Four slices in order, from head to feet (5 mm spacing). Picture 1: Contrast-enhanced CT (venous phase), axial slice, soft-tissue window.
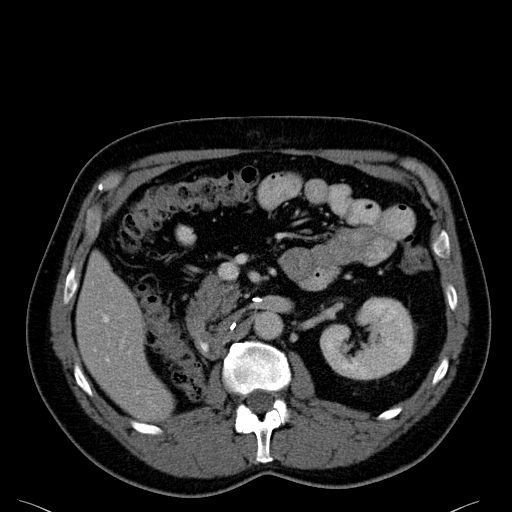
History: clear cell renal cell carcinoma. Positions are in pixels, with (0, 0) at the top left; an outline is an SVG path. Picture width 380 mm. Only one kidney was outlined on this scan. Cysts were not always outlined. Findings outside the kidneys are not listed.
FINDINGS: Left kidney: 72 × 59 mm; outline M371 297H387L399 301L407 310L414 330L412 350L407 363L397 370L369 380L349 378L334 372L319 346L322 330L332 323L346 324L351 331L349 342L354 343L349 352L353 355L360 348V342H367L370 333L355 320L363 302Z.
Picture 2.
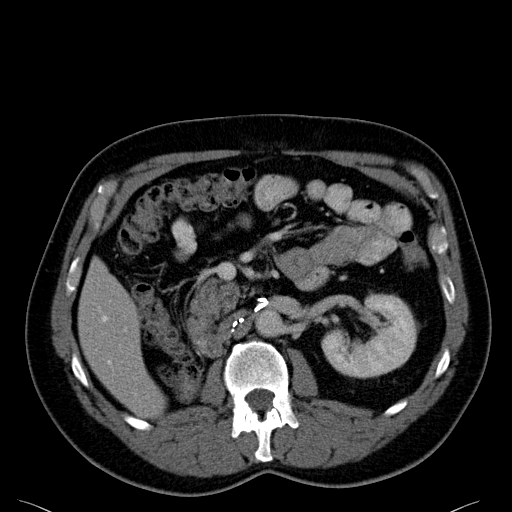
FINDINGS: The picture shows the left kidney, 73 × 60 mm; outline M370 293L393 294L408 306L416 325L415 344L408 360L391 371L366 378L345 375L335 370L321 348L325 332L339 323L348 331L351 340L357 338L367 341L372 328L358 318L354 308L363 303Z.
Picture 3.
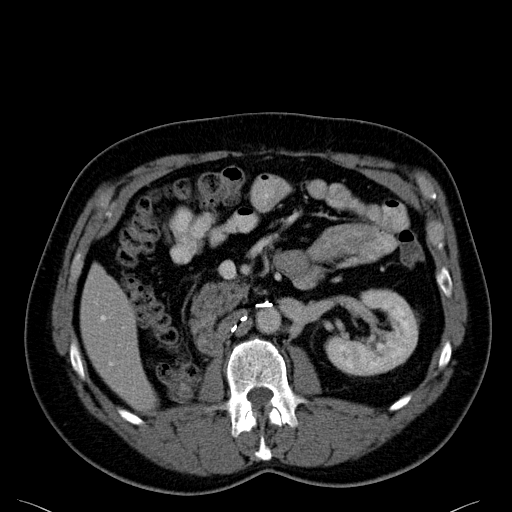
FINDINGS: The left kidney is seen (73 × 58 mm); outline M371 289L395 292L408 303L417 323L416 345L407 360L386 372L368 376L351 375L335 367L327 357L324 345L336 326L343 323L351 340L367 338L371 333L366 321L356 318V325L351 311L361 293Z.
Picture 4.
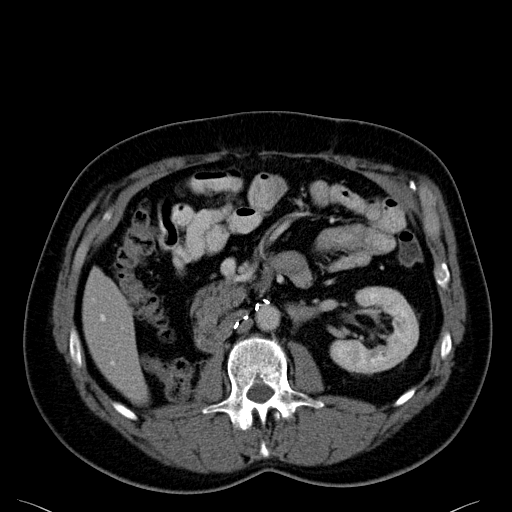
FINDINGS: The picture shows the left kidney, 72 × 61 mm; outline M370 286L388 287L400 292L414 312L418 325L416 345L406 359L389 369L371 374L350 372L331 360L329 347L335 339L336 332L342 327L361 335L364 345L368 347L384 344V340L377 333L373 339L370 337L371 331L383 333L392 330L390 319L382 312L379 314L381 326L366 314H355L358 324L346 320V318L359 307L355 299L358 290Z.